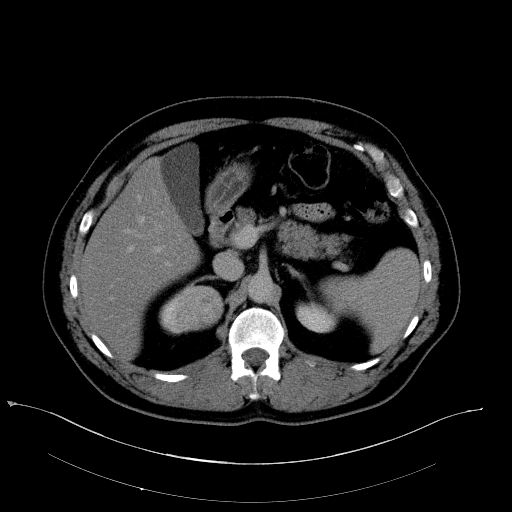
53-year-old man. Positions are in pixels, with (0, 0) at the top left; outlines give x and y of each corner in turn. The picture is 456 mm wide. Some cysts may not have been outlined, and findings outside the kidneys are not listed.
| Finding | Details | Position |
|---|---|---|
| Right kidney | – | <outline>183 289 177 296 173 308 173 321 184 332 177 334 167 333 158 321 158 312 163 302</outline> |
| Tumor in the upper pole of the right kidney | 4.8 cm in long axis | <outline>190 285 213 287 221 296 223 310 221 317 210 327 185 332 180 329 174 322 174 309 180 291</outline> |
| Left kidney | 4.2 cm in long axis | <outline>316 301 338 312 339 318 336 327 329 332 319 333 303 326 296 317 296 303</outline> |
Tissue diagnosis of the tumor in the upper pole of the right kidney: clear cell renal cell carcinoma.
Axial slice of a contrast-enhanced CT, soft-tissue window.